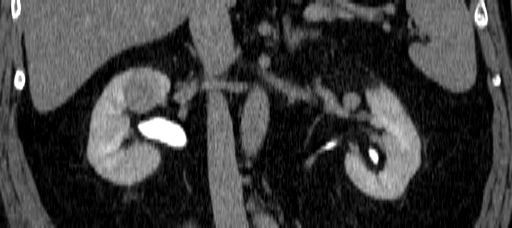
Coronal reformat of a delayed-phase CT, soft-tissue window (W 450, L 110).
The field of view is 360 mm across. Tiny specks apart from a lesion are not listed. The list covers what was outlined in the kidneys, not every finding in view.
- Right kidney (part 1 of 3)
- Right kidney (part 2 of 3)
- Right kidney (part 3 of 3)
- Right renal mass: 35 × 33 mm
- Left kidney (part 1 of 2): 13 mm in long axis
- Left kidney (part 2 of 2): 82 × 55 mm
Tissue diagnosis of the right renal mass: renal cell carcinoma of the clear cell type.